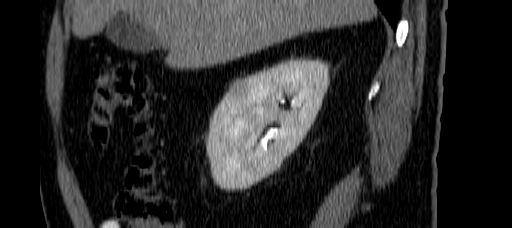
Contrast-enhanced CT (delayed phase), sagittal reformat, soft-tissue window (W 450, L 110).
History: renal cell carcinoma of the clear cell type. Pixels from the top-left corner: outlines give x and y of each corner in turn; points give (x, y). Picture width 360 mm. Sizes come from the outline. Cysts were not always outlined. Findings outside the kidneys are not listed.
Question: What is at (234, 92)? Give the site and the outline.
Answer: Outer part of the tumor in the right kidney, 22 mm in long axis; <outline>245 75 249 75 253 86 251 95 249 98 242 102 236 102 227 94 226 91 227 86 232 79 241 78</outline>.
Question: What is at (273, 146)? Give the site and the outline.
Answer: Right kidney, 117 mm in long axis; <outline>289 57 319 57 330 66 330 84 316 120 303 141 275 173 241 191 225 191 213 184 204 137 210 115 224 93 236 103 242 102 252 95 252 72 269 68</outline>.